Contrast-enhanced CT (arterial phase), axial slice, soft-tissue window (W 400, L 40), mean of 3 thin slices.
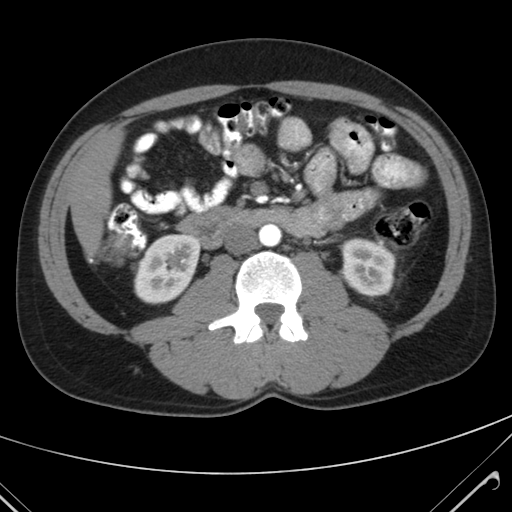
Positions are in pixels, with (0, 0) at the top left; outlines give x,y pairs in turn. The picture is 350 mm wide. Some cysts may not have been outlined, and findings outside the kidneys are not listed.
FINDINGS:
1. Right kidney: 5.7 × 3.8 cm, averaging 120 HU; outline (173,234,192,236,198,240,200,246,198,262,191,280,182,293,172,300,161,303,141,300,135,292,134,280,138,261,152,242).
2. The left kidney is seen (4.6 × 3.6 cm, about 115 HU); outline (351,239,364,239,381,245,393,253,393,281,387,293,366,295,355,290,344,279,342,248,344,242).